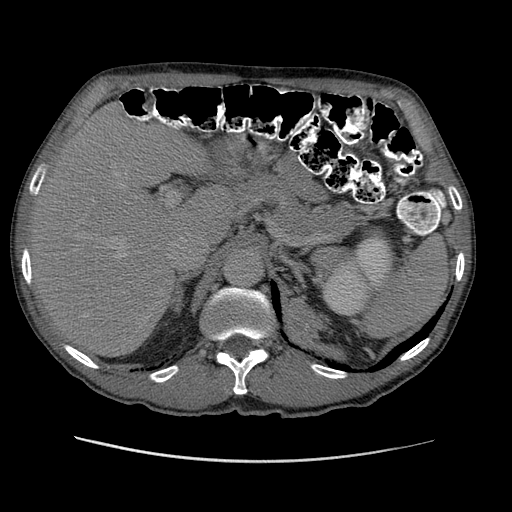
TECHNIQUE: Axial slice of a contrast-enhanced CT (delayed phase), soft-tissue window (W 450, L 110).
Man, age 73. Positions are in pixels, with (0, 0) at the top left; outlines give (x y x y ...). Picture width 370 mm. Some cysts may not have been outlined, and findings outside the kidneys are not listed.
FINDINGS: The left kidney is seen (averaging 135 HU); outline (379 228 394 252 393 269 383 284 370 293 360 312 350 316 335 312 323 299 323 281 341 260 350 255 362 235).